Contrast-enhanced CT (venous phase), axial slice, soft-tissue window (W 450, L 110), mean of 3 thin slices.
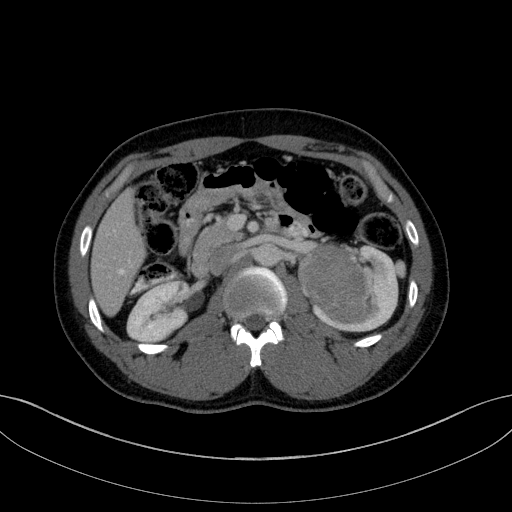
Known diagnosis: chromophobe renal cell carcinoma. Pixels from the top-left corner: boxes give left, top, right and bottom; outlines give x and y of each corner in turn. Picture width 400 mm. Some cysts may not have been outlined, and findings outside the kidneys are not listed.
[{"finding": "right kidney", "details": "61 × 38 mm, about 175 HU", "outline": "<outline>178 280 186 282 188 293 180 304 186 318 179 328 156 342 138 341 128 335 129 315 142 294 161 283</outline>"}, {"finding": "edge of the right renal cyst", "details": "5 × 2 mm", "box": "<box>179 285 181 290</box>"}, {"finding": "mass in the left kidney", "details": "65 mm in long axis, mean 90 HU", "outline": "<outline>322 244 346 246 365 276 364 308 353 321 341 321 327 314 310 302 301 289 299 262</outline>"}, {"finding": "left kidney", "details": "about 160 HU", "outline": "<outline>371 246 386 253 394 263 398 295 393 314 387 322 372 330 359 332 341 330 322 322 313 312 311 303 341 322 353 322 362 314 367 295 366 276 348 247</outline>"}]